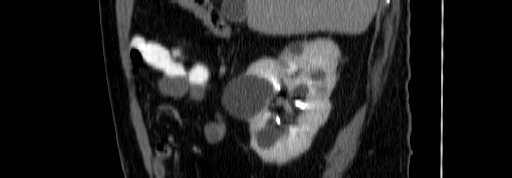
Sagittal reformat of a contrast-enhanced CT, soft-tissue window (W 450, L 110).
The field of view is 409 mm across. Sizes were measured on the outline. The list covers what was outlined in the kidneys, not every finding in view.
| Finding | Details |
|---|---|
| Right renal cyst (no. 1) | 43 × 35 mm, about 15 HU |
| Right renal cyst (no. 2) | 25 mm in long axis, averaging 20 HU |
| Right kidney | – |
| Outer part of the right renal cyst (no. 3) | 14 × 13 mm |
| Right renal cyst (no. 4) (part 1 of 2) | 8 × 7 mm |
| Right renal cyst (no. 4) (part 2 of 2) | 11 × 9 mm |